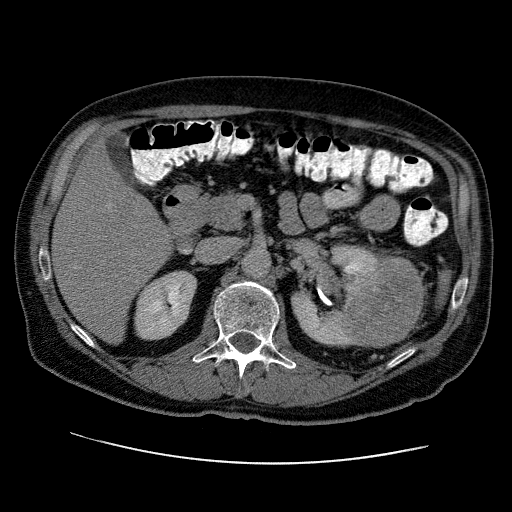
Picture 1: Axial slice of a delayed-phase CT, soft-tissue window.
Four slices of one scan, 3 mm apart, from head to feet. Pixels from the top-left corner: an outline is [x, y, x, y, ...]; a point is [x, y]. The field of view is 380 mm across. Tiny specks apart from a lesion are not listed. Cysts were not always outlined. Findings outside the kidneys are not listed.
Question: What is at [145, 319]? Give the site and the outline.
Answer: Right kidney, 61 × 40 mm; outline [175, 271, 191, 274, 196, 280, 196, 287, 185, 322, 165, 338, 147, 340, 140, 338, 135, 331, 134, 315, 142, 289, 156, 279].
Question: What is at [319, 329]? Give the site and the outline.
Answer: Left kidney; outline [335, 245, 360, 247, 369, 251, 375, 258, 370, 267, 355, 275, 345, 290, 339, 323, 343, 332, 353, 345, 344, 347, 327, 346, 311, 339, 300, 327, 291, 304, 292, 294, 302, 285, 310, 290, 313, 301, 320, 309, 327, 311, 330, 309, 321, 302, 313, 284, 305, 281, 320, 256].
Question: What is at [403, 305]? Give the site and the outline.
Answer: Tumor in the left kidney, 75 × 57 mm; outline [376, 257, 405, 258, 417, 269, 425, 290, 417, 321, 406, 338, 399, 342, 379, 348, 355, 345, 347, 337, 340, 323, 348, 286, 357, 273, 373, 264].
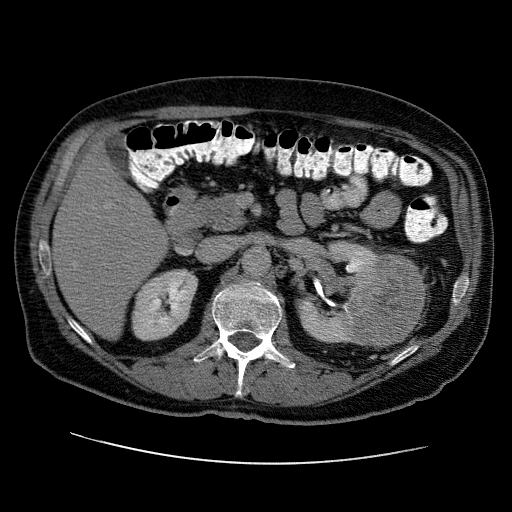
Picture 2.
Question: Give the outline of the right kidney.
Answer: Outline [172, 270, 186, 270, 195, 275, 197, 286, 185, 321, 167, 337, 150, 341, 136, 338, 131, 317, 136, 294, 141, 286, 152, 278], 64 × 41 mm.
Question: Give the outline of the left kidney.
Answer: Outline [345, 240, 368, 248, 375, 256, 355, 275, 347, 295, 342, 324, 351, 342, 326, 343, 315, 340, 303, 329, 295, 302, 301, 297, 299, 290, 303, 286, 307, 292, 315, 294, 311, 277, 319, 252, 332, 242].
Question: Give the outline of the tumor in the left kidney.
Answer: Outline [376, 254, 401, 255, 415, 264, 425, 286, 423, 307, 417, 323, 403, 342, 376, 349, 353, 343, 345, 331, 343, 320, 355, 276, 372, 262], 76 × 58 mm.
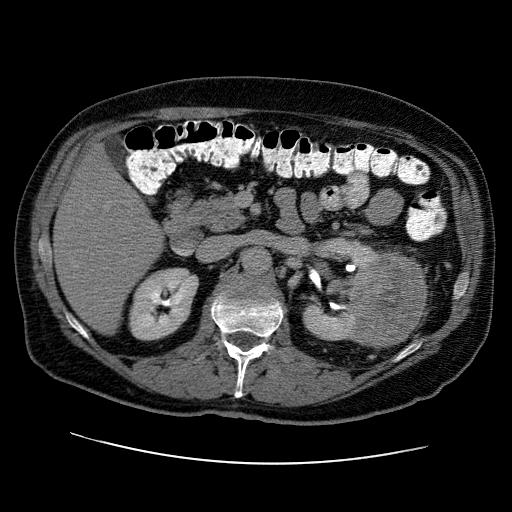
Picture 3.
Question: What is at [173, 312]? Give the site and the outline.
Answer: Right kidney, 65 × 44 mm; outline [175, 268, 186, 269, 196, 275, 198, 285, 190, 312, 178, 329, 157, 340, 141, 340, 134, 337, 129, 326, 129, 311, 133, 295, 143, 280, 158, 271].
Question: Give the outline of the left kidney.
Answer: Outline [342, 237, 357, 240, 371, 247, 375, 254, 361, 266, 345, 292, 350, 339, 327, 341, 317, 338, 305, 327, 302, 312, 307, 300, 302, 297, 314, 293, 326, 312, 329, 309, 328, 300, 337, 300, 337, 295, 328, 295, 317, 291, 309, 278, 316, 259, 314, 252, 316, 244, 329, 238].
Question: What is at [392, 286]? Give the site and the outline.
Answer: Tumor in the left kidney, 77 × 60 mm; outline [398, 251, 414, 257, 420, 265, 426, 286, 424, 309, 418, 325, 404, 341, 379, 349, 361, 345, 352, 341, 349, 335, 346, 292, 361, 266, 370, 261, 376, 252].
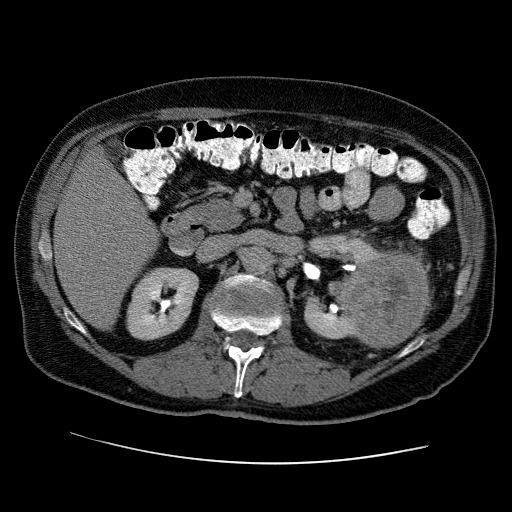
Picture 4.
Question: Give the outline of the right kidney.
Answer: Outline [158, 268, 186, 269, 196, 274, 198, 287, 190, 312, 181, 327, 153, 340, 133, 337, 126, 325, 126, 314, 133, 289, 139, 279], 66 mm in long axis.
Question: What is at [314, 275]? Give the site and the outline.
Answer: Left kidney (part 1 of 2), 16 × 12 mm; outline [310, 263, 317, 264, 322, 267, 322, 269, 322, 271, 320, 274, 319, 280, 316, 283, 307, 278, 307, 276, 309, 274, 311, 271, 311, 266, 310, 264].
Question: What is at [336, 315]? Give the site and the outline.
Answer: Left kidney (part 2 of 2); outline [343, 234, 358, 237, 374, 250, 370, 258, 360, 262, 352, 274, 344, 277, 335, 293, 335, 299, 343, 307, 344, 313, 351, 326, 351, 337, 329, 339, 321, 337, 310, 330, 304, 320, 304, 290, 307, 288, 312, 289, 314, 294, 323, 297, 323, 303, 327, 304, 334, 299, 333, 296, 327, 293, 328, 282, 342, 279, 346, 273, 341, 268, 340, 261, 321, 258, 309, 252, 309, 240, 319, 235].
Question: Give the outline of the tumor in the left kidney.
Answer: Outline [411, 240, 424, 252, 429, 306, 418, 327, 398, 346, 380, 349, 369, 347, 353, 337, 343, 307, 336, 299, 339, 285, 360, 262, 373, 255, 374, 249, 402, 249, 411, 252], 86 × 67 mm.
Tissue diagnosis of the tumor in the left kidney: clear cell RCC.